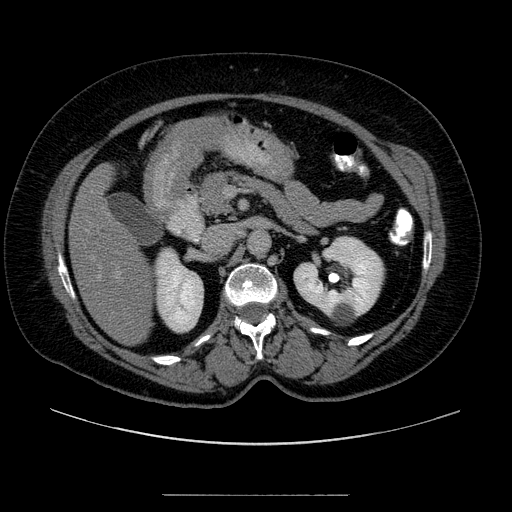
Axial slice of a delayed-phase CT, soft-tissue window.
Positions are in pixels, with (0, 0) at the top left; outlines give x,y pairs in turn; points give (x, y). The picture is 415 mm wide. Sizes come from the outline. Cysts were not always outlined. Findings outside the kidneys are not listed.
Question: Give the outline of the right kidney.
Answer: Outline (164,246,171,246,175,249,182,264,200,276,204,286,204,301,198,320,194,328,183,333,175,333,168,329,158,315,155,305,154,262,159,248), 73 mm in long axis.
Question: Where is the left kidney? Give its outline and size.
Answer: Outline (344,235,364,242,381,257,386,270,377,300,365,313,358,316,355,315,353,305,343,301,335,304,329,316,304,300,293,280,293,272,296,267,312,261,316,254,321,253,336,237), 76 × 67 mm.
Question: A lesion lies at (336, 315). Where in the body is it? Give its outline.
Answer: Cyst in the upper pole of the left kidney, 22 mm in long axis; outline (341,302,353,305,355,317,352,322,342,326,336,325,329,317,335,304).